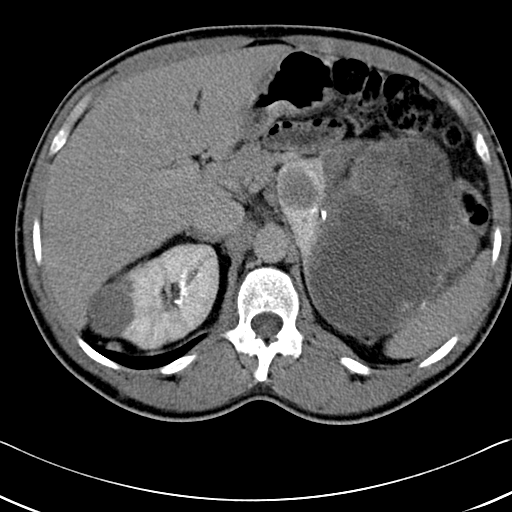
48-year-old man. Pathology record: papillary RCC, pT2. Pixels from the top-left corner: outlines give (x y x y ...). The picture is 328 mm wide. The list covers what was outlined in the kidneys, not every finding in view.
The picture shows the right kidney, 82 × 56 mm, about 120 HU; outline (203 243 211 246 217 256 218 288 210 311 199 326 178 340 157 349 139 348 120 336 137 315 135 283 124 273 174 246). The left kidney (part 1 of 2) is seen; outline (300 157 320 157 322 165 322 175 316 176 301 165 286 163 290 160). The left kidney (part 2 of 2) is seen (averaging 115 HU); outline (323 201 326 214 317 221 308 251 302 256 283 209 305 212). Mass in the left kidney: 137 × 135 mm, mean 35 HU; outline (401 135 430 138 445 154 450 169 451 183 460 201 462 219 471 226 478 240 472 258 437 293 420 303 412 315 395 329 376 337 345 334 325 319 311 299 305 280 303 257 309 251 318 221 326 214 324 202 322 200 305 211 287 208 282 210 276 191 277 177 281 167 289 164 297 165 316 177 321 177 323 174 322 154 337 146 362 140 395 138).
Delayed-phase CT, axial slice, soft-tissue window (W 300, L 70).